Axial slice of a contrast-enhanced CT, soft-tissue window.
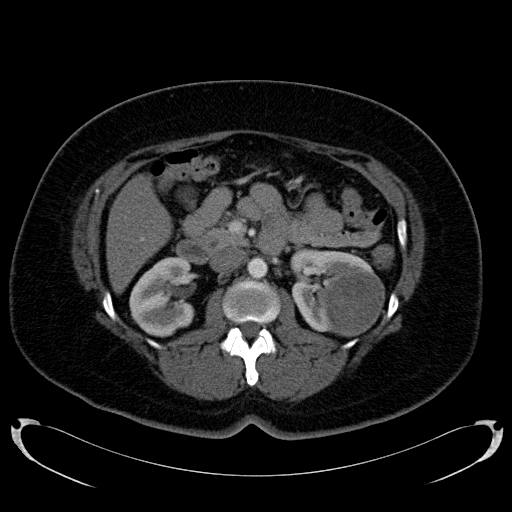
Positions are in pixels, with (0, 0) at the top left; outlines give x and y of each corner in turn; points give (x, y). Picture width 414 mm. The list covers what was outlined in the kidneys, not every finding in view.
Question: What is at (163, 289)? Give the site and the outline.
Answer: Right kidney, 6.8 × 5.4 cm; <outline>177 257 185 259 190 266 192 291 185 299 193 308 192 320 188 326 177 328 168 336 148 334 132 317 129 304 131 292 139 278 155 263 164 258</outline>.
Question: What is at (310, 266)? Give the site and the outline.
Answer: Left kidney; <outline>297 250 347 252 364 259 374 273 360 268 350 268 328 280 318 299 330 331 318 331 309 326 301 315 292 296 291 289 296 279 290 268 290 261</outline>.
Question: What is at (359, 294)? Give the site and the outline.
Answer: Tumor in the left kidney, 5.8 × 5.0 cm; <outline>350 269 360 269 377 276 382 284 384 299 374 324 364 332 352 336 340 335 330 330 319 295 328 280</outline>.
The tumor in the left kidney proved to be papillary RCC.